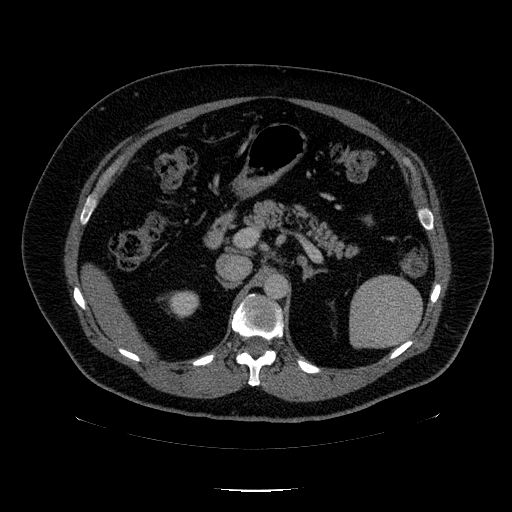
TECHNIQUE: Contrast-enhanced CT, axial slice, soft-tissue window (W 450, L 110).
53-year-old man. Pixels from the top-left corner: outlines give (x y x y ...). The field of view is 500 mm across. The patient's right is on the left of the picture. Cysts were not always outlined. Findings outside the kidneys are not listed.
FINDINGS: The right kidney is seen (36 mm in long axis); outline (189 290 198 295 199 305 190 316 178 318 171 312 167 300 164 297 173 291).